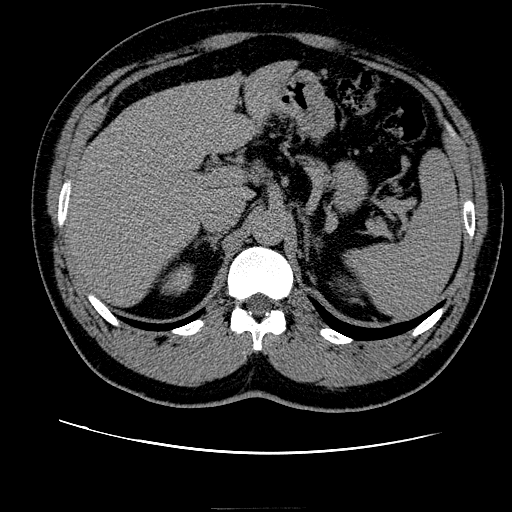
Axial slice of a delayed-phase CT, soft-tissue window, mean of 5 thin slices.
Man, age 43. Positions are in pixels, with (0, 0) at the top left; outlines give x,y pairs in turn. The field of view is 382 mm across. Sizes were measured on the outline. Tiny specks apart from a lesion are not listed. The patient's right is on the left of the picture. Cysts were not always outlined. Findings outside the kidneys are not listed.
The picture shows the right kidney, 3.1 × 1.9 cm; outline (184,263,188,263,193,266,193,277,187,291,178,295,165,295,161,293,161,287,163,279,174,268). The left kidney is seen (2.0 × 1.0 cm); outline (343,277,349,283,351,281,353,281,359,287,358,293,352,294,349,290,342,292,340,291,337,278).